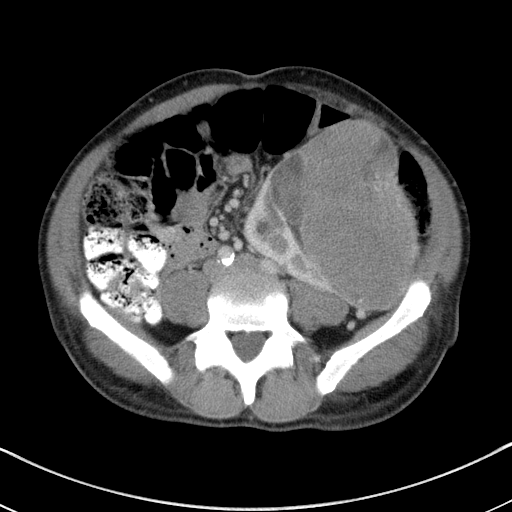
Picture 1: Venous-phase CT, axial slice, soft-tissue window (W 350, L 50).
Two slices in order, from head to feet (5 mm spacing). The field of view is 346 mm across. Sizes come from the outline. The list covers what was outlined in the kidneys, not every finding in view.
FINDINGS:
1. The picture shows the left kidney, averaging 100 HU.
2. The picture shows a tumor in the left kidney, 131 × 86 mm, averaging 55 HU.
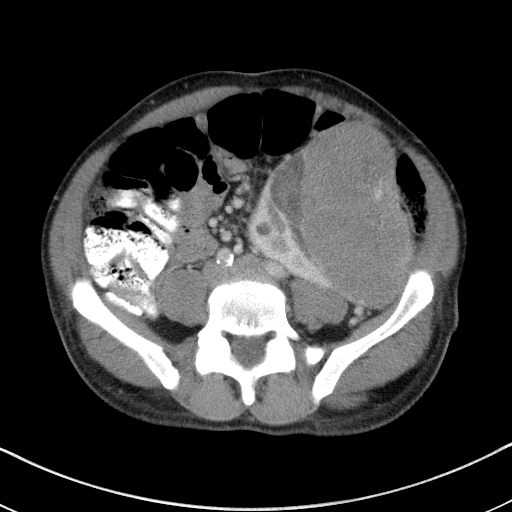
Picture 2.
FINDINGS:
1. The picture shows the left kidney, about 110 HU.
2. A tumor in the left kidney is seen (129 mm in long axis, about 55 HU).
IMPRESSION: Pathology of the tumor in the left kidney: papillary RCC.